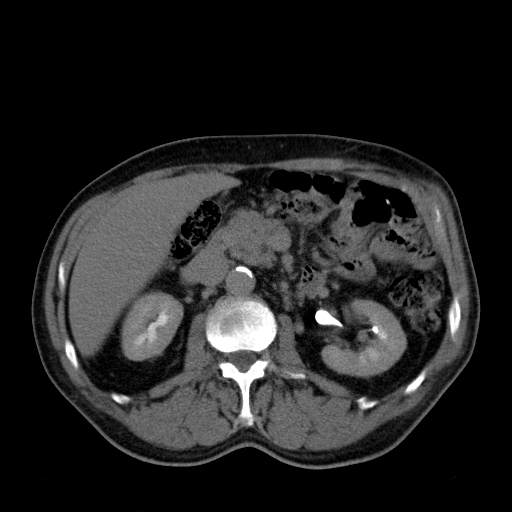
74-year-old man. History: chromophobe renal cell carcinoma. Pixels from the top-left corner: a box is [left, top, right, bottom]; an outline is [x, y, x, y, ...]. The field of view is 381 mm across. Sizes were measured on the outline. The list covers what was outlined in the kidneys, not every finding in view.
The picture shows the right kidney, 58 × 40 mm, mean 95 HU; outline [154, 290, 171, 294, 181, 303, 183, 312, 170, 342, 161, 355, 140, 361, 127, 359, 121, 347, 121, 329, 125, 314, 133, 300, 143, 293]. The picture shows the outer part of the tumor in the left kidney, 9 × 5 mm; box [345, 312, 352, 322]. The picture shows the left kidney, 66 × 60 mm, about 80 HU; outline [355, 298, 371, 299, 378, 302, 390, 310, 398, 319, 406, 339, 406, 347, 399, 359, 393, 366, 379, 374, 367, 378, 343, 374, 330, 368, 324, 363, 321, 356, 320, 355, 320, 352, 327, 344, 325, 341, 324, 334, 331, 330, 331, 326, 336, 323, 338, 319, 346, 328, 339, 333, 339, 337, 347, 341, 351, 348, 355, 350, 357, 349, 359, 343, 356, 339, 358, 331, 361, 329, 366, 329, 369, 327, 366, 324, 357, 323, 354, 324, 347, 323, 346, 322, 345, 318, 349, 323, 351, 322, 352, 319, 349, 312, 345, 312, 344, 314, 344, 310, 347, 308, 348, 303].
Contrast-enhanced CT (delayed phase), axial slice, soft-tissue window (W 400, L 90).